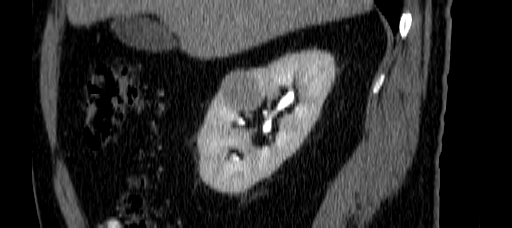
Sagittal reformat of a delayed-phase CT, soft-tissue window.
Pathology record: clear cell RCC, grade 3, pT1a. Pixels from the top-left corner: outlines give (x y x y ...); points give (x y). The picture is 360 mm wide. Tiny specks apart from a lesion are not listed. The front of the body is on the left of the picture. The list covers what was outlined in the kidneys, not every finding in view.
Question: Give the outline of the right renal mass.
Answer: Outline (237 68 254 68 265 79 267 87 265 98 260 106 254 109 231 109 225 106 219 90 222 79 228 72), 34 mm in long axis.
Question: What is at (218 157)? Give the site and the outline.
Answer: Right kidney; outline (314 46 333 54 336 65 335 79 323 104 318 120 300 149 271 177 257 182 240 195 229 195 215 191 200 180 197 172 196 136 215 93 219 93 222 102 230 109 253 111 252 120 248 117 245 119 246 126 252 128 257 125 253 142 256 145 262 146 268 140 260 130 261 111 267 105 268 86 257 68 289 50 308 50).